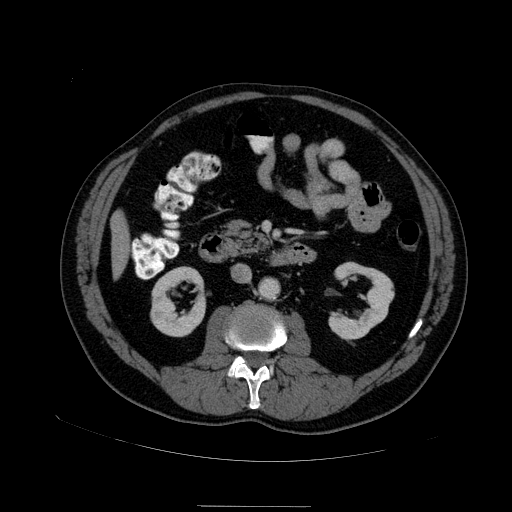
Axial slice of a contrast-enhanced CT, soft-tissue window (W 450, L 110).
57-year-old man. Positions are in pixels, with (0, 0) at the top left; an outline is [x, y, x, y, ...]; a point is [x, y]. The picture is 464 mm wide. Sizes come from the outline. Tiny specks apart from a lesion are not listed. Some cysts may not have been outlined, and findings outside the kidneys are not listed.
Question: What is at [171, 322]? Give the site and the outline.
Answer: Right kidney, 66 × 52 mm, about 155 HU; outline [176, 267, 190, 267, 199, 272, 204, 283, 204, 317, 191, 333, 177, 337, 162, 333, 150, 318, 152, 289, 156, 281, 166, 272].
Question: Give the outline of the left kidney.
Answer: Outline [345, 262, 356, 262, 383, 272, 390, 277, 394, 288, 394, 296, 386, 318, 362, 338, 351, 340, 340, 338, 331, 331, 328, 322, 329, 312, 339, 309, 343, 313, 346, 311, 348, 316, 355, 317, 354, 310, 362, 311, 368, 306, 358, 297, 358, 293, 366, 294, 372, 284, 367, 278, 360, 274, 357, 280, 348, 280, 347, 285, 343, 286, 335, 279, 334, 271], averaging 155 HU.